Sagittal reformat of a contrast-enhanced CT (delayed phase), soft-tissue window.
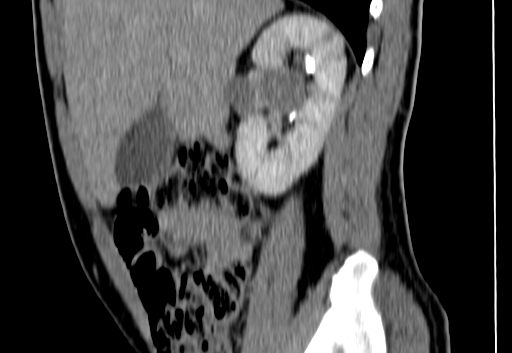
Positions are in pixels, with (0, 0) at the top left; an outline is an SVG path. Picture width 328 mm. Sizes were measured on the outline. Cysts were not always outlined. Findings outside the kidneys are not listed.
The right kidney is seen; outline M303 12L323 17L342 34L345 43L347 70L334 122L314 165L287 192L268 197L245 183L236 168V130L241 118L251 117L260 109L284 114L301 108L308 93V84L302 72L294 67L268 66L256 76L247 74L253 66L252 50L261 30L277 17Z.